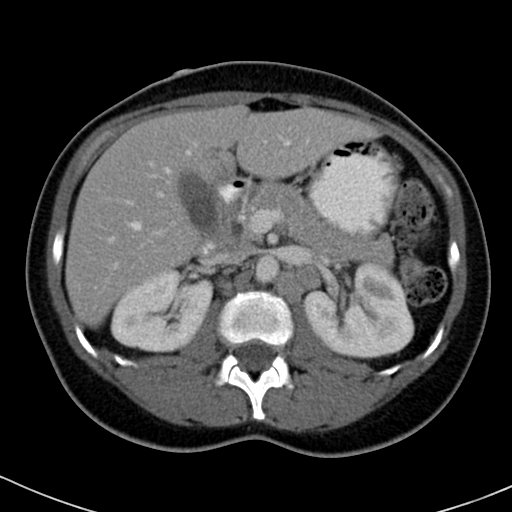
Picture 1: Axial slice of a venous-phase CT, soft-tissue window (W 450, L 110).
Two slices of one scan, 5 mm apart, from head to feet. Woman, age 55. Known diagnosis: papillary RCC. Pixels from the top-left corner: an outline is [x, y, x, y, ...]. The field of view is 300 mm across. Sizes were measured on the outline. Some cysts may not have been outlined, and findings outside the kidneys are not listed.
[{"finding": "right kidney", "details": "66 mm in long axis, mean 185 HU", "outline": "[161, 271, 177, 271, 189, 280, 205, 279, 213, 285, 213, 295, 199, 329, 191, 342, 177, 350, 144, 351, 125, 346, 111, 333, 112, 312, 120, 298, 128, 289]"}, {"finding": "left kidney", "details": "68 × 56 mm", "outline": "[362, 264, 378, 265, 392, 272, 405, 294, 414, 323, 414, 334, 406, 347, 391, 355, 372, 359, 340, 355, 325, 346, 313, 333, 303, 302, 304, 297, 313, 290, 324, 289, 331, 281, 352, 277, 357, 266]"}]
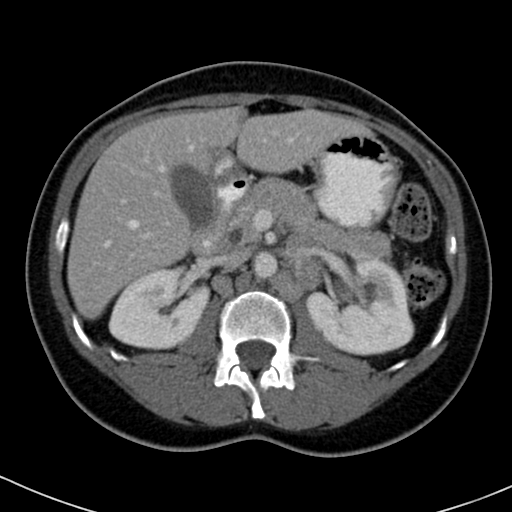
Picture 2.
[{"finding": "right kidney", "details": "63 × 46 mm, mean 180 HU", "outline": "[179, 267, 194, 282, 204, 285, 209, 290, 209, 298, 195, 329, 174, 347, 137, 347, 119, 341, 110, 332, 109, 321, 116, 299, 128, 284, 148, 272]"}, {"finding": "left kidney", "details": "67 mm in long axis", "outline": "[357, 258, 377, 258, 392, 265, 405, 285, 414, 333, 410, 341, 397, 350, 377, 355, 354, 355, 339, 350, 326, 341, 313, 325, 306, 302, 307, 296, 316, 290, 325, 291, 326, 283, 351, 268]"}, {"finding": "edge of the tumor in the left kidney", "details": "8 × 8 mm", "outline": "[368, 283, 375, 285, 374, 293, 371, 296, 366, 296, 363, 289, 365, 284]"}]